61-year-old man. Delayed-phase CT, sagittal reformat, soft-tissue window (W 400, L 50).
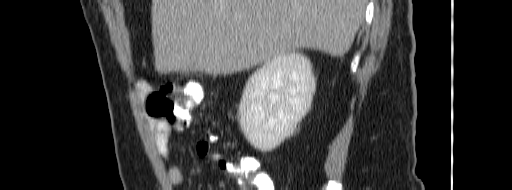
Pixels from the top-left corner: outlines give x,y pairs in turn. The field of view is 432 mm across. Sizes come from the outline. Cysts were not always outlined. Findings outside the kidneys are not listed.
- Right kidney: 92 mm in long axis, averaging 150 HU; outline (299,50,310,59,315,75,315,91,310,109,289,138,272,150,258,150,245,139,236,117,245,83,252,71,280,53)